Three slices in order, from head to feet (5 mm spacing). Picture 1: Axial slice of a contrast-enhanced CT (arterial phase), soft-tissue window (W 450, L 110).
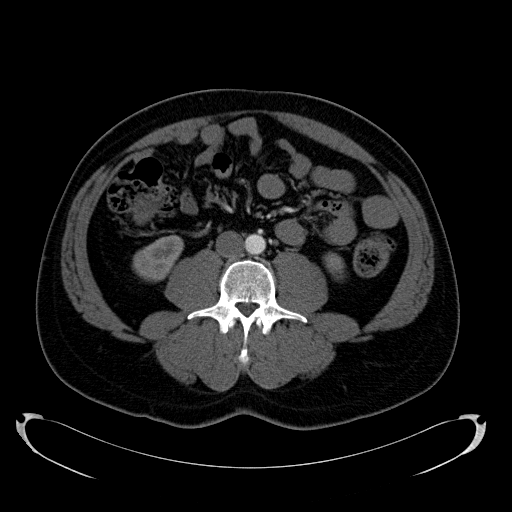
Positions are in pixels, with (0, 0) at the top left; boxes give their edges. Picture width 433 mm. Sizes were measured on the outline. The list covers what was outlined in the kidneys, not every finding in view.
The picture shows the right kidney, 5.0 × 3.2 cm; box (left=131, top=234, right=184, bottom=282). The picture shows the left kidney, 2.8 × 1.6 cm; box (left=322, top=251, right=345, bottom=281).
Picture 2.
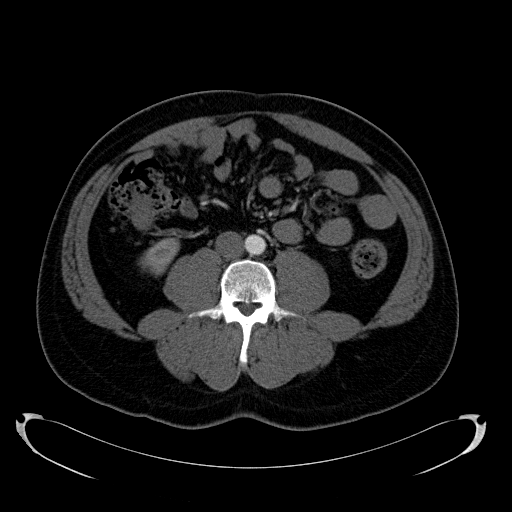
Right kidney: 4.0 cm in long axis; box (left=138, top=237, right=180, bottom=276).
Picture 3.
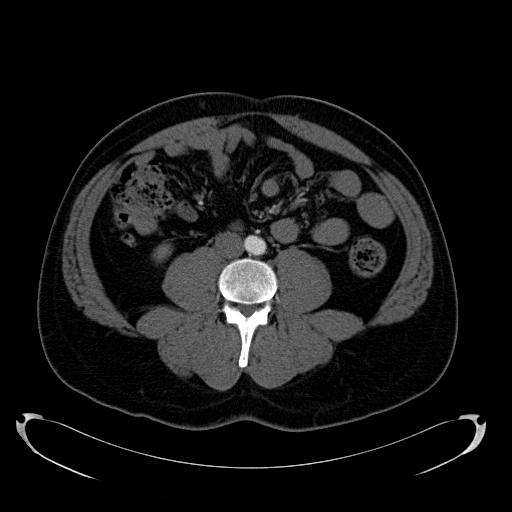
The picture shows the right kidney, 2.0 × 1.4 cm; box (left=153, top=242, right=172, bottom=262).